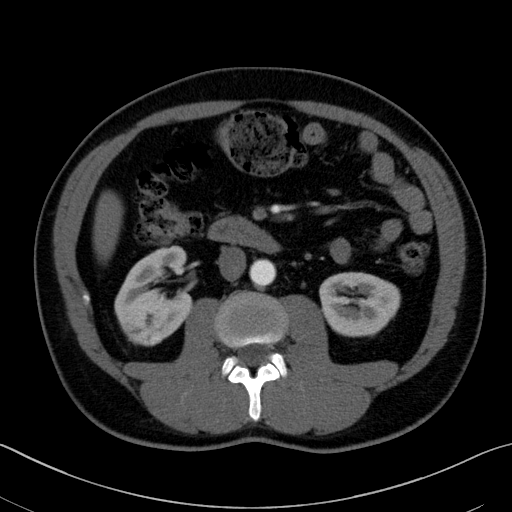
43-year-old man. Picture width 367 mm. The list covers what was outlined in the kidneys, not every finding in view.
Tumor in the right kidney: 3.5 cm in long axis. The right kidney is seen. The left kidney is seen (6.0 × 4.8 cm).
The tumor in the right kidney proved to be clear cell RCC.
Axial slice of a contrast-enhanced CT, soft-tissue window.